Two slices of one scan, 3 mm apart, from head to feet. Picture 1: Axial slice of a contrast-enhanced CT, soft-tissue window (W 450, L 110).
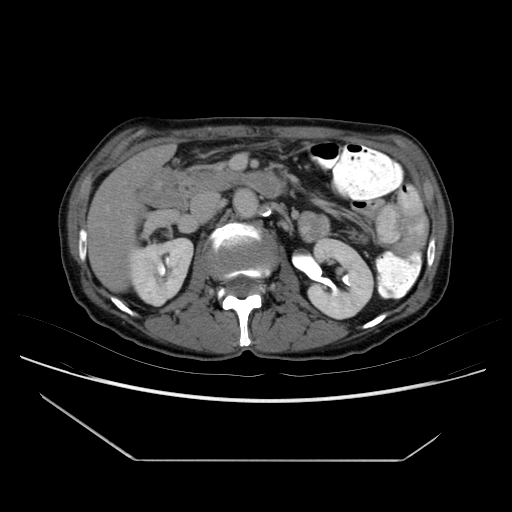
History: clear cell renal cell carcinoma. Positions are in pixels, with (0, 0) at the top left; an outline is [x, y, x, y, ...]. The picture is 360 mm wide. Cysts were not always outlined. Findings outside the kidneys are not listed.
The picture shows the right kidney, 5.5 × 4.4 cm, mean 190 HU; outline [166, 234, 186, 237, 192, 242, 193, 254, 179, 290, 159, 306, 144, 302, 132, 287, 128, 257, 130, 251, 154, 238, 164, 241, 165, 238, 162, 235]. Left kidney: 5.9 × 4.7 cm, about 210 HU; outline [333, 239, 348, 244, 362, 257, 371, 273, 373, 286, 370, 298, 350, 317, 339, 319, 328, 316, 308, 297, 307, 291, 317, 265, 314, 248, 319, 240].
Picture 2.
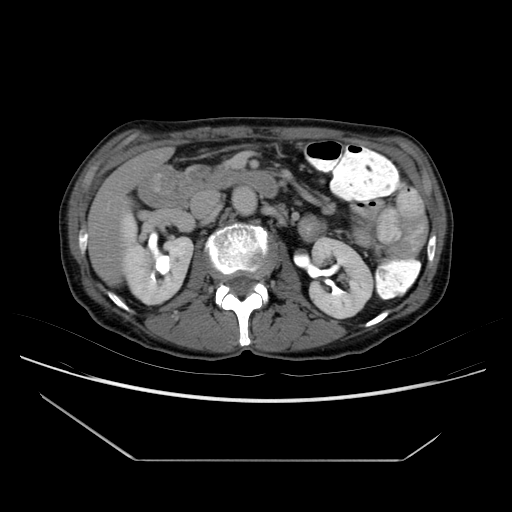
Right kidney: 6.9 cm in long axis; outline [127, 212, 133, 212, 139, 227, 144, 222, 150, 231, 155, 232, 160, 246, 167, 232, 187, 236, 192, 241, 192, 256, 181, 286, 172, 298, 160, 304, 142, 303, 134, 297, 127, 285, 122, 267, 123, 243, 119, 223]. The picture shows the left kidney, 6.0 cm in long axis; outline [320, 238, 334, 239, 351, 246, 370, 272, 370, 297, 352, 316, 338, 318, 328, 315, 310, 298, 309, 287, 315, 269, 311, 251].